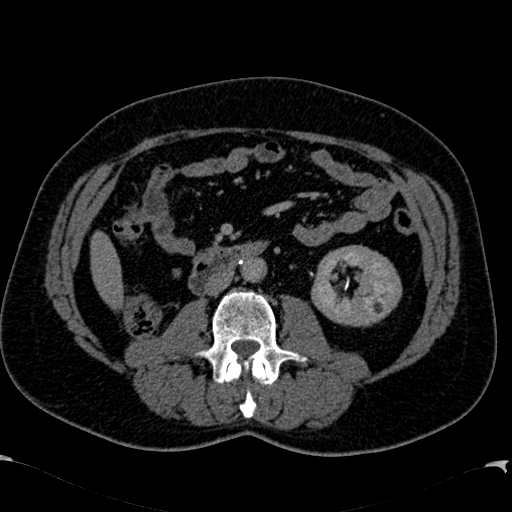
Picture 1: Delayed-phase CT, axial slice, soft-tissue window, mean of 3 thin slices.
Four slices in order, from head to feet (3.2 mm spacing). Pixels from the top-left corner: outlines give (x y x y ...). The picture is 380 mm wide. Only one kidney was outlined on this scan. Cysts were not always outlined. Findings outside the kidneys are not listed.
- Left kidney: 6.9 × 6.1 cm; outline (361 245 386 257 394 266 401 285 401 295 395 307 379 321 365 326 335 322 322 314 312 302 310 291 319 262 330 251)
- Mass in the lower pole of the left kidney: 1.0 × 0.9 cm; outline (375 300 380 301 383 306 382 311 378 313 374 312 371 306)
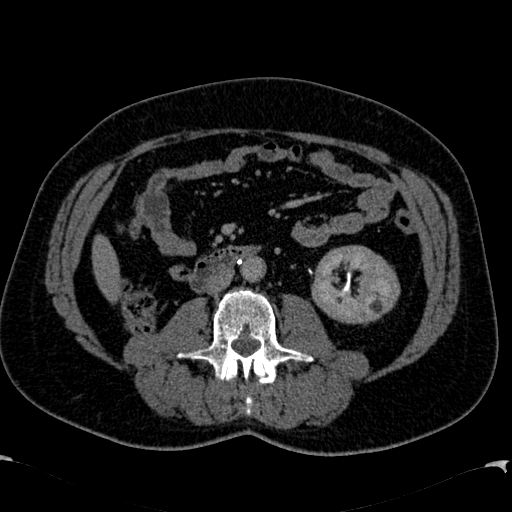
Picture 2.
- Left kidney: 6.7 cm in long axis; outline (350 245 364 246 380 255 393 267 400 290 388 312 365 324 348 323 330 317 314 303 311 296 314 271 318 262 332 249)
- Mass in the lower pole of the left kidney: 1.2 × 1.0 cm; outline (377 298 381 301 383 307 382 311 378 313 370 309 369 307 369 303)
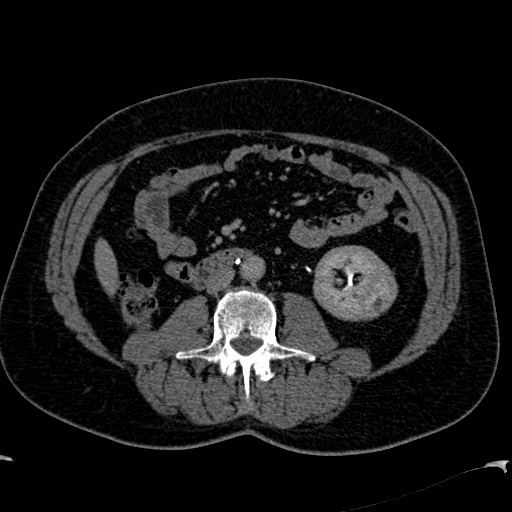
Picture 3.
- Left kidney: 6.5 cm in long axis; outline (350 245 362 246 372 251 388 265 397 284 397 293 385 312 371 319 353 321 332 315 317 303 312 288 314 269 319 259 331 249)
- Mass in the lower pole of the left kidney: 1.1 × 0.8 cm; outline (376 298 379 298 381 299 381 305 379 311 376 311 371 306)
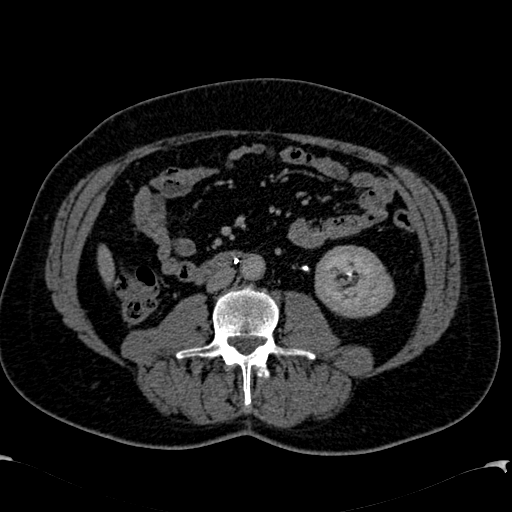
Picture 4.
- Left kidney: 6.2 cm in long axis; outline (334 247 362 247 381 261 392 281 394 291 391 299 380 311 359 317 345 316 332 311 316 295 314 287 316 265 324 253)